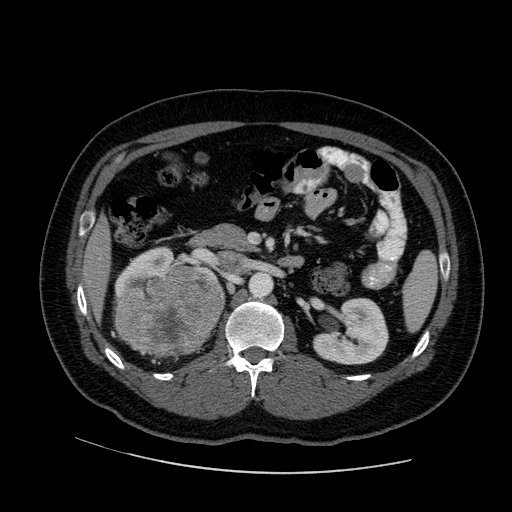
Picture 1: Contrast-enhanced CT, axial slice, soft-tissue window. 412 mm wide.
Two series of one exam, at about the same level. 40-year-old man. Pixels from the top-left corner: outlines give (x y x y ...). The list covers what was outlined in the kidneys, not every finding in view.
FINDINGS:
1. Right kidney: outline (158 246 169 247 174 256 180 254 192 263 209 268 213 272 189 266 188 263 173 264 160 275 147 280 142 287 133 287 116 297 114 286 117 276 131 258).
2. The region outlined for the mass in the right kidney is seen; outline (173 265 200 268 215 274 223 289 225 303 209 337 197 351 159 358 132 349 118 337 114 325 114 307 116 297 125 291 142 288 147 280 161 275).
3. Left kidney: 62 × 51 mm; outline (353 298 365 298 375 302 383 316 388 338 385 348 375 360 366 363 338 363 325 359 317 354 313 347 315 336 325 333 336 333 340 337 347 336 349 325 345 322 341 310 345 301).
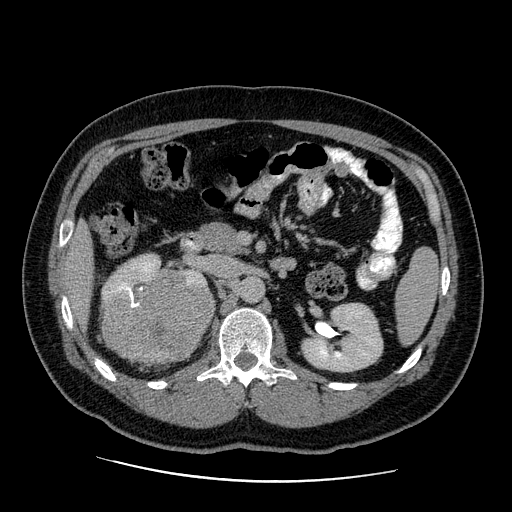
Picture 2: Axial slice of a delayed-phase CT, soft-tissue window (W 360, L 60). 397 mm wide.
FINDINGS:
1. Right kidney (part 1 of 2): outline (154 252 160 256 163 265 169 261 175 266 173 268 163 268 150 279 133 286 130 289 114 293 101 304 101 289 104 281 117 265 140 253).
2. The picture shows the right kidney (part 2 of 2), outline (177 267 190 268 200 273 204 277 207 284 197 275 177 269).
3. The picture shows the region outlined for the mass in the right kidney, outline (163 269 181 270 197 275 211 292 215 301 215 309 201 339 187 359 161 365 132 363 104 344 100 326 100 307 114 294 150 280).
4. Left kidney: 64 mm in long axis; outline (341 304 367 305 377 321 383 342 378 360 365 368 344 372 319 369 311 365 302 353 301 342 309 337 315 324 329 319 330 311).
IMPRESSION: Pathology of the mass in the right kidney: clear cell RCC.